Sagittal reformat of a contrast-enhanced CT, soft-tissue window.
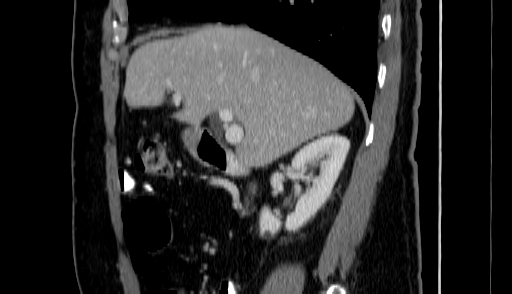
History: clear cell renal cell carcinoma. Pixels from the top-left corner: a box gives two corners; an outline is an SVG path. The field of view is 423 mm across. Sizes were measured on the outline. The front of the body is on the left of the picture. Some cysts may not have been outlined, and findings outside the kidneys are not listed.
- Right renal cyst: 9 × 7 mm; box x1=262 y1=230 x2=272 y2=238
- Right kidney: outline M329 133H336L347 137L349 140V151L328 199L303 226L292 232L282 227L274 235L267 229L261 235L259 222L260 212L263 206L280 209L283 220L288 211L287 208H282V204L284 198L291 192L292 182L289 178L284 182L283 191L281 193L279 186V176L283 167L290 162L291 158L296 152L311 140Z